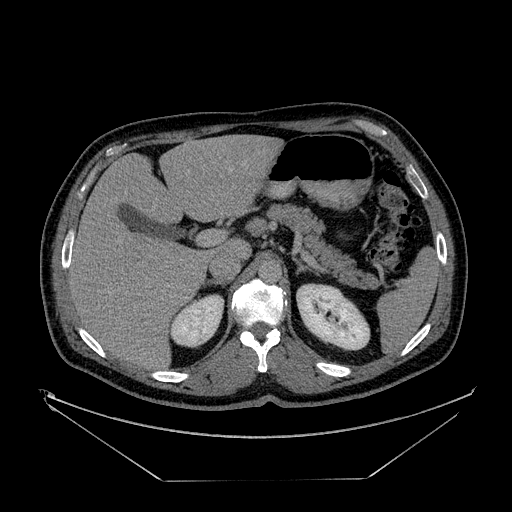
Picture 1: Axial slice of a contrast-enhanced CT, soft-tissue window (W 400, L 90).
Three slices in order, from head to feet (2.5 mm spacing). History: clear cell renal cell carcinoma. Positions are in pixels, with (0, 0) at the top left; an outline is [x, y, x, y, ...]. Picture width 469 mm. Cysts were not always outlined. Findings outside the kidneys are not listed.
Right kidney: 61 × 38 mm, mean 160 HU; outline [216, 294, 223, 297, 223, 313, 213, 336, 195, 347, 179, 345, 174, 342, 170, 335, 172, 320, 180, 310, 192, 301, 207, 295]. The left kidney is seen (82 × 48 mm, averaging 160 HU); outline [306, 283, 318, 283, 340, 289, 354, 302, 368, 324, 370, 334, 367, 344, 358, 350, 346, 350, 321, 341, 302, 321, 296, 304, 297, 288].
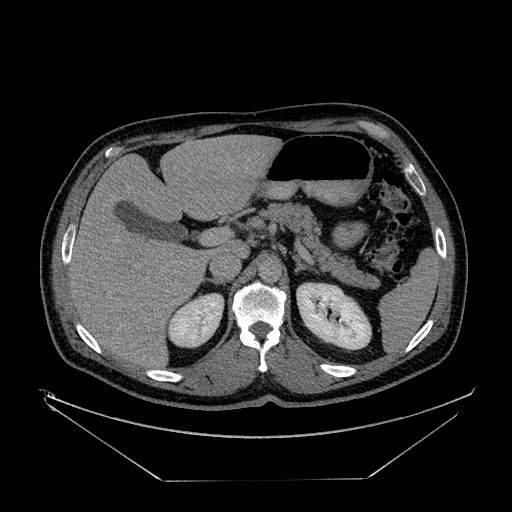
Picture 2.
Right kidney: 64 × 40 mm, about 165 HU; outline [217, 293, 223, 296, 223, 312, 219, 326, 208, 341, 191, 348, 175, 345, 170, 341, 168, 327, 176, 310, 198, 296]. The picture shows the left kidney, 84 × 49 mm, about 165 HU; outline [308, 282, 337, 285, 352, 297, 371, 326, 368, 344, 357, 350, 347, 350, 314, 336, 301, 318, 296, 304, 297, 287].
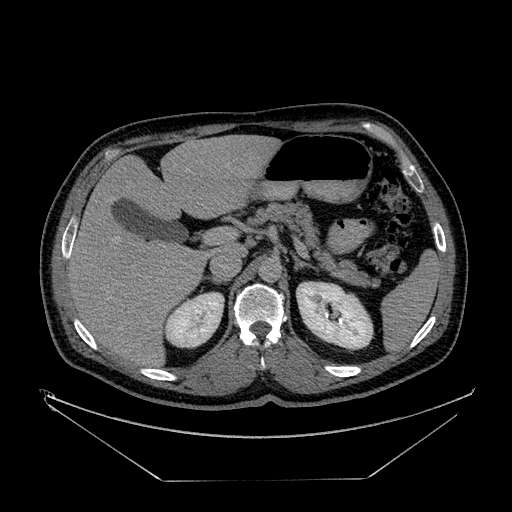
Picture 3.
The right kidney is seen (67 mm in long axis, averaging 165 HU); outline [222, 293, 224, 300, 222, 317, 209, 340, 192, 348, 177, 347, 166, 341, 165, 324, 172, 310, 198, 294]. Left kidney: 85 mm in long axis, mean 165 HU; outline [304, 281, 335, 283, 346, 292, 354, 292, 372, 320, 373, 334, 368, 345, 352, 350, 314, 335, 302, 321, 296, 301, 296, 287].